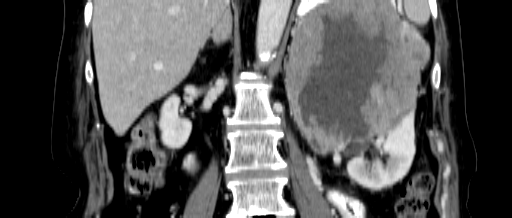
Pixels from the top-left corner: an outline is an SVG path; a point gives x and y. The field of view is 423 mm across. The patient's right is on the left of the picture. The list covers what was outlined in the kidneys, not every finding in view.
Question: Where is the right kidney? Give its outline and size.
Answer: Outline M173 94L180 98L178 110L180 114L184 118H189L191 123V132L181 147H166L163 144L159 126L163 103Z, 45 × 27 mm, about 165 HU.
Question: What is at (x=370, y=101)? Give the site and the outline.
Answer: Region outlined for the mass in the left kidney; outline M376 3L387 6L397 15L405 37L404 44L396 54L392 67L393 75L400 82L407 80L409 76L413 79L417 95L416 105L412 111L399 118L392 129L369 141L344 150L315 153L301 136L292 117L286 89L284 64L288 59L293 28L317 6H367Z.
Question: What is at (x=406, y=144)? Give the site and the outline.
Answer: Left kidney; outline M414 110L416 149L407 175L396 183L379 190H370L352 180L346 168L349 158L340 156L337 152L362 145L395 127L399 118Z.
Tissue diagnosis of the mass in the left kidney: clear cell renal cell carcinoma.
Contrast-enhanced CT, coronal reformat, soft-tissue window (W 300, L 70).